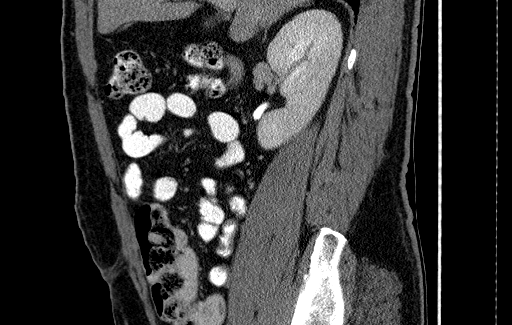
Sagittal reformat of a contrast-enhanced CT (delayed phase), soft-tissue window (W 450, L 110).
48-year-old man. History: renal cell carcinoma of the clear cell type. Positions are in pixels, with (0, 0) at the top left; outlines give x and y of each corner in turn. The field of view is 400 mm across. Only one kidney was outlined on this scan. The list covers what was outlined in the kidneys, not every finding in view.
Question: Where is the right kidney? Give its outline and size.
Answer: <outline>313 9 330 12 340 23 342 47 323 101 310 120 298 132 278 145 267 147 261 145 257 133 259 122 264 114 283 106 285 101 278 91 275 74 267 60 267 50 270 42 285 23 300 13</outline>, 118 × 56 mm, about 180 HU.